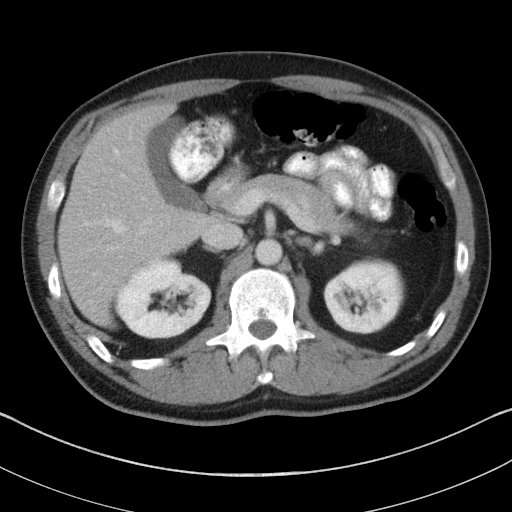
Venous-phase CT, axial slice, soft-tissue window (W 400, L 50).
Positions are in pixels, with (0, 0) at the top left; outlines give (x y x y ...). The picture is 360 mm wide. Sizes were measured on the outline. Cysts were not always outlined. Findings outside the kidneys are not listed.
[{"finding": "right kidney", "details": "69 mm in long axis", "outline": "(174 258 179 261 182 271 202 279 210 289 210 301 203 316 189 330 171 337 148 338 132 332 116 314 114 306 118 289 139 268 157 259)"}, {"finding": "left kidney", "details": "59 × 52 mm", "outline": "(380 259 394 263 403 283 402 303 394 320 382 329 369 333 342 329 333 320 324 301 323 291 328 280 355 261)"}]